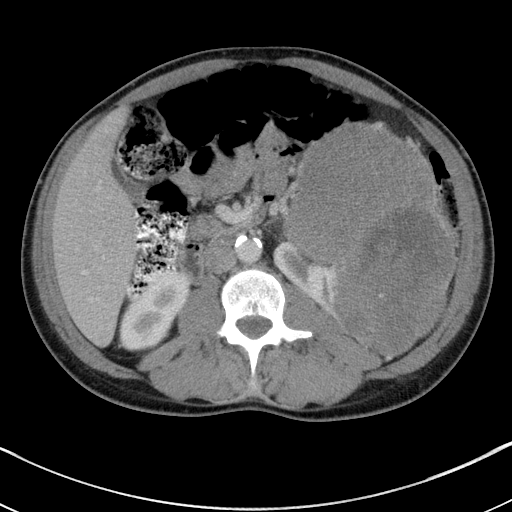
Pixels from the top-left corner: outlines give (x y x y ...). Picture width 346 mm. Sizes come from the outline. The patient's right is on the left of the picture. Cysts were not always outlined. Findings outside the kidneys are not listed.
| Finding | Details | Position |
|---|---|---|
| Right kidney | 66 mm in long axis, averaging 120 HU | outline (176 271 188 275 190 289 187 299 175 315 167 335 147 349 125 349 120 341 120 324 126 307 134 296 160 273) |
| Left kidney | – | outline (284 236 297 252 330 270 330 295 326 309 287 280 274 264 273 252) |
| Left renal mass | 160 × 110 mm, about 50 HU | outline (368 123 378 128 383 126 421 152 431 165 445 213 458 236 455 267 440 319 432 331 417 340 410 349 394 356 384 356 368 349 341 330 326 310 331 296 330 269 297 252 283 233 283 217 287 211 288 197 296 187 298 165 305 151 324 135 346 125) |
Pathology of the left renal mass: papillary RCC.
Contrast-enhanced CT (venous phase), axial slice, soft-tissue window (W 350, L 50).